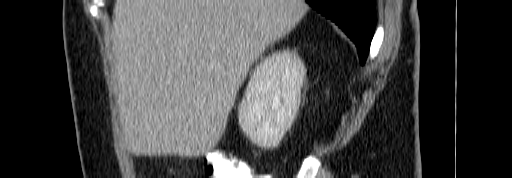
Delayed-phase CT, sagittal reformat, soft-tissue window (W 350, L 50).
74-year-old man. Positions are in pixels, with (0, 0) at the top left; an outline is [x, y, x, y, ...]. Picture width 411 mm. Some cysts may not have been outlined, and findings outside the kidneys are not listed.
[{"finding": "right kidney", "details": "84 × 47 mm, mean 120 HU", "outline": "[275, 50, 295, 50, 305, 67, 305, 80, 297, 115, 290, 129, 274, 149, 262, 149, 251, 142, 241, 130, 238, 123, 237, 106, 243, 95, 251, 72, 260, 60]"}]